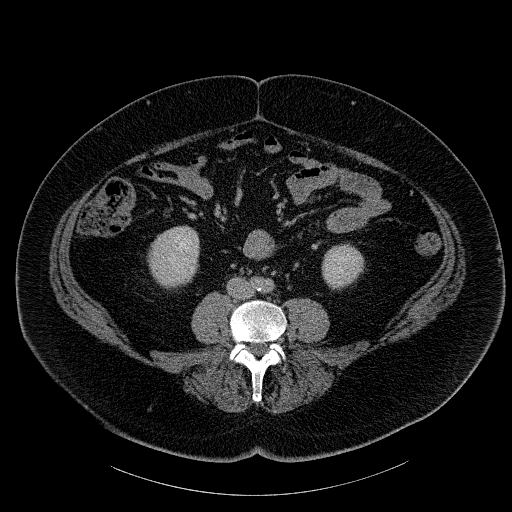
Picture 1: Delayed-phase CT, axial slice, soft-tissue window (W 360, L 60).
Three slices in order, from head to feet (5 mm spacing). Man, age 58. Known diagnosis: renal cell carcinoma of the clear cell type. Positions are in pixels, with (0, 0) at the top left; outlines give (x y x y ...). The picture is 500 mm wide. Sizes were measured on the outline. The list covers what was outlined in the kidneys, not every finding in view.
Right kidney: 66 × 52 mm, mean 90 HU; outline (187 225 196 231 199 239 198 267 190 282 176 289 166 289 159 286 150 273 146 258 148 249 157 234 172 227). The picture shows the left kidney, 49 mm in long axis, mean 90 HU; outline (337 244 351 244 362 254 365 263 363 272 355 282 338 290 330 289 325 283 321 272 323 256 327 250).
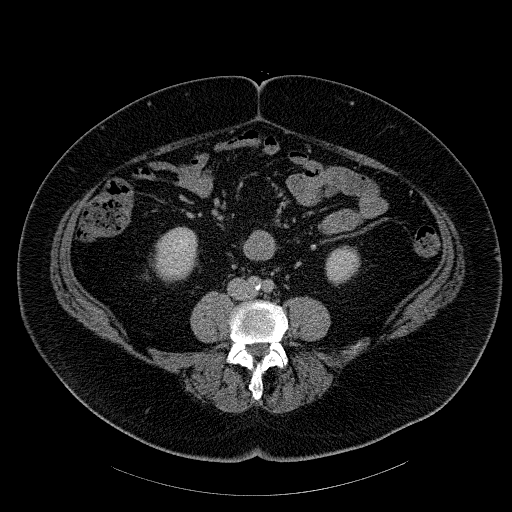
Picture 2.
The right kidney is seen (58 mm in long axis, about 85 HU); outline (187 227 196 236 195 265 185 279 166 282 157 276 152 266 154 245 162 234 171 229). The picture shows the left kidney, 42 × 33 mm, averaging 80 HU; outline (338 247 353 247 359 254 360 263 358 271 344 283 334 285 327 280 324 268 328 254).
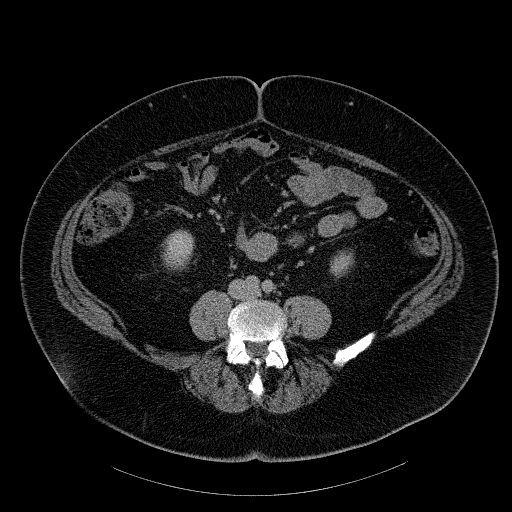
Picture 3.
Right kidney: 42 × 32 mm; outline (179 229 187 231 191 233 193 237 194 246 192 255 186 267 180 270 168 269 167 267 164 266 163 260 161 258 161 254 164 249 161 245 165 237 174 231). Left kidney: 30 mm in long axis, averaging 40 HU; outline (340 250 349 251 353 255 354 262 348 273 336 277 330 273 330 260).